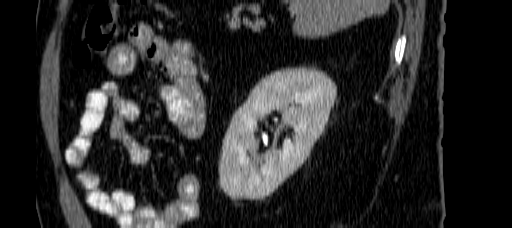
Sagittal reformat of a delayed-phase CT, soft-tissue window (W 450, L 110).
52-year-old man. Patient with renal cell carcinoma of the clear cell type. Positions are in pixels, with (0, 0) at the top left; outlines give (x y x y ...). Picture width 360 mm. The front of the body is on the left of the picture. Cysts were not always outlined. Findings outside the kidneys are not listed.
- Left kidney: 111 × 61 mm; outline (281 68 316 68 325 72 335 83 336 99 323 133 312 146 302 165 266 198 230 198 219 184 219 161 223 140 232 114 244 102 256 82 270 72)